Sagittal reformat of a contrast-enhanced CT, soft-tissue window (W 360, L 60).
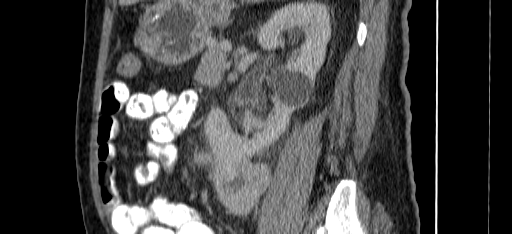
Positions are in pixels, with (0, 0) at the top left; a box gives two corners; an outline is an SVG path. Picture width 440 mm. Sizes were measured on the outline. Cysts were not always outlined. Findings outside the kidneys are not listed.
FINDINGS:
1. The picture shows a left renal cyst (part 1 of 4), 69 mm in long axis; outline M213 150L223 155L247 157L255 163L260 162L269 166V184L260 196L257 205L254 206L250 212L239 216L226 212L224 206L216 196L209 177V166L198 165L194 161L198 152Z.
2. Left renal cyst (part 2 of 4): 5 × 4 mm; box x1=238 y1=100 x2=242 y2=104.
3. The picture shows a left renal cyst (part 3 of 4), 19 × 12 mm; outline M253 86L257 88L259 97L262 98V100H258L257 107L256 104H251L249 100L251 98V88Z.
4. A left renal cyst (part 4 of 4) is seen (41 × 31 mm); outline M278 66H283L293 72L303 73L311 80L313 91L308 101L301 107L281 104L267 84V79L272 70Z.
5. Left kidney (part 1 of 2): outline M271 96H275L281 105L296 108L284 133L249 158L218 153L211 149L206 139L204 122L214 107L222 109L231 126L240 134L244 132L236 119L237 114H256L258 105L264 100L269 109L272 105Z.
6. The left kidney (part 2 of 2) is seen (73 mm in long axis, averaging 90 HU); outline M315 0L328 7L331 33L324 60L313 84L307 75L283 65L287 54L298 44H290L286 33L284 48L280 47L269 51L258 43L260 26L273 12L288 3Z.